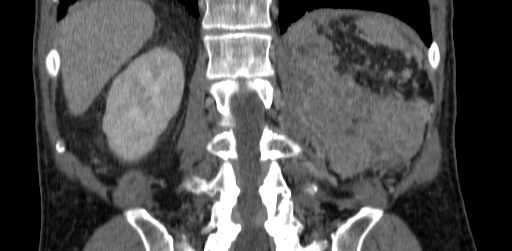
Contrast-enhanced CT (delayed phase), coronal reformat, soft-tissue window (W 450, L 110).
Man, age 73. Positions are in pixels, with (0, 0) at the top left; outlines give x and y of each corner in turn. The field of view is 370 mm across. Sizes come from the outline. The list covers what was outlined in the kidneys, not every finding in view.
[{"finding": "right kidney", "details": "8.9 × 5.2 cm, averaging 150 HU", "outline": "<outline>157 47 169 48 180 57 184 69 184 87 179 108 146 155 133 162 120 160 110 150 102 129 110 85 140 54</outline>"}, {"finding": "tumor in the left kidney", "details": "9.3 × 6.8 cm, mean 80 HU", "outline": "<outline>341 74 349 74 355 82 372 91 394 95 414 102 424 117 422 140 415 155 401 170 368 169 350 177 340 176 331 169 323 150 322 133 310 123 305 112 304 97 311 80 328 80</outline>"}]
The tumor in the left kidney proved to be renal cell carcinoma of the clear cell type.